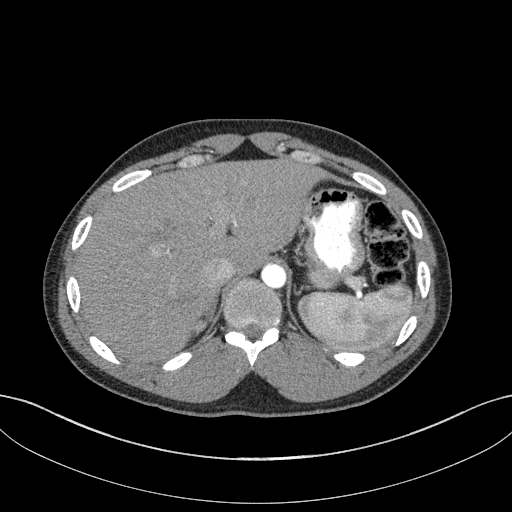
Picture 1: Arterial-phase CT, axial slice, soft-tissue window (W 400, L 40).
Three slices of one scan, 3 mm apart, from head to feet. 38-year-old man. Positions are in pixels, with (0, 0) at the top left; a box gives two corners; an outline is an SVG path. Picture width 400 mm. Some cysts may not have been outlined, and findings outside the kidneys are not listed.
- Right kidney: 1.0 × 0.7 cm; box x1=196 y1=321 x2=205 y2=331
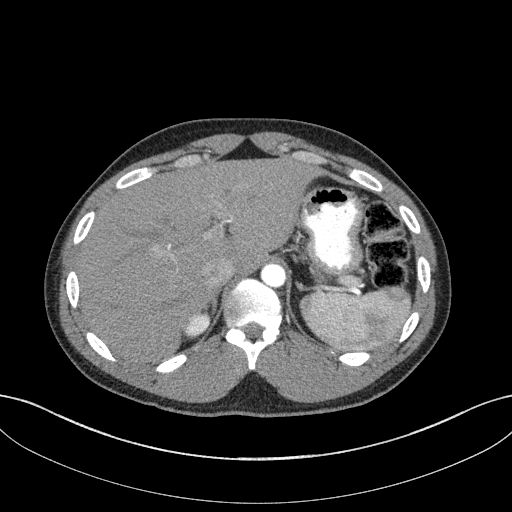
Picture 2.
- Right kidney: 2.4 cm in long axis, about 150 HU; outline M201 313H207L209 322L204 332L194 337L186 336L184 329L189 318Z
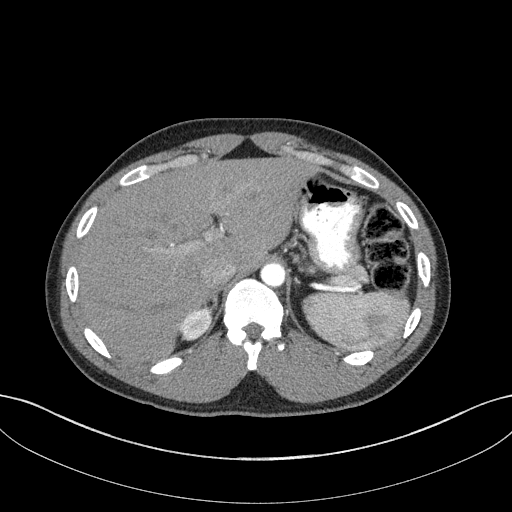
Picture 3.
- Right kidney: 3.3 × 2.0 cm, averaging 150 HU; outline M203 307H210L211 321L204 333L192 340L182 339L179 325L184 316L194 310Z